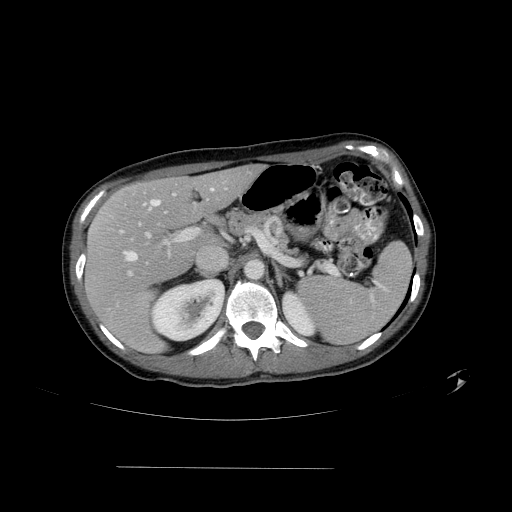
Axial slice of a contrast-enhanced CT (venous phase), soft-tissue window (W 400, L 90).
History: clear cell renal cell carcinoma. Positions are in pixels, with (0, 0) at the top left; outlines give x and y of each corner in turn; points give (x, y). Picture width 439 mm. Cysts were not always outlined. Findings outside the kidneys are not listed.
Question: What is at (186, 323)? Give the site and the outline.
Answer: Right kidney, 7.1 × 4.8 cm; <outline>205 279 218 279 223 284 224 296 219 314 206 331 196 337 178 341 166 338 154 330 151 308 165 290 179 284</outline>.
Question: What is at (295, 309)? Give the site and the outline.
Answer: Left kidney, about 200 HU; <outline>289 290 294 292 315 326 314 334 308 336 298 333 285 318 282 299 285 291</outline>.